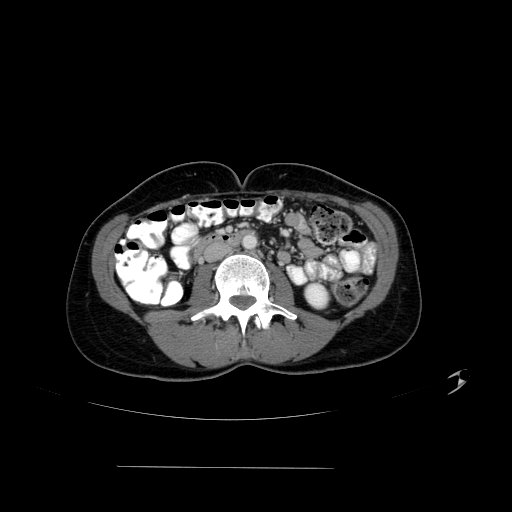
Picture 1: Contrast-enhanced CT (venous phase), axial slice, soft-tissue window (W 400, L 90).
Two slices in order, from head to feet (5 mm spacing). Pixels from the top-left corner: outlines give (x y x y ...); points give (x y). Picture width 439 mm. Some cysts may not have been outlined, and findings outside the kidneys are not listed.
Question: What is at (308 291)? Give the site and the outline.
Answer: Left kidney, 26 mm in long axis; outline (319 283 324 285 329 298 326 307 318 310 311 307 304 298 304 288 306 284).
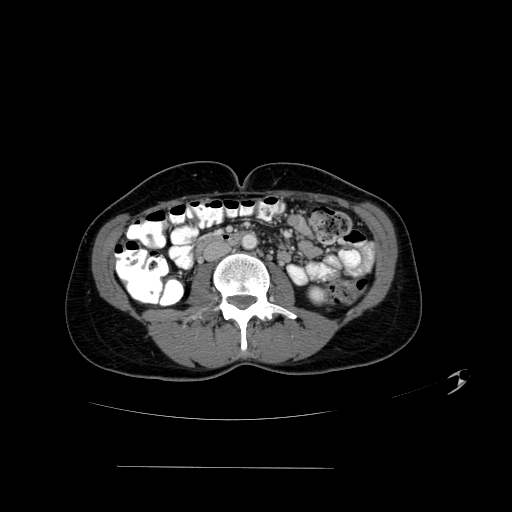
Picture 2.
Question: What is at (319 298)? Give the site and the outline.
Answer: Left kidney, 18 × 15 mm; outline (311 286 317 286 323 290 324 294 322 303 316 304 312 303 307 296 306 292).